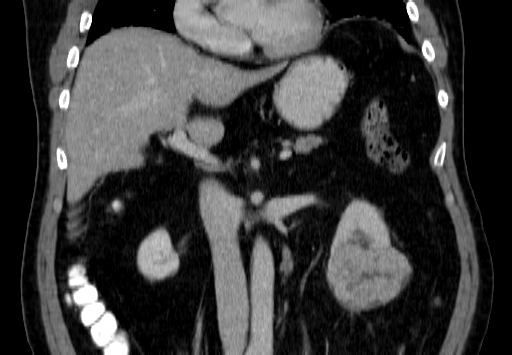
TECHNIQUE: Contrast-enhanced CT (venous phase), coronal reformat, soft-tissue window.
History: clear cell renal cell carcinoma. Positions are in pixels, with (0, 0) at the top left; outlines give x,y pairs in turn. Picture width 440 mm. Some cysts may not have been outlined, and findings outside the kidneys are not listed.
FINDINGS:
1. The picture shows the right kidney, 46 × 37 mm; outline (162,227,178,254,179,264,172,275,164,278,147,278,138,267,137,253,143,239).
2. The picture shows the left kidney, outline (356,198,368,201,380,210,388,227,391,246,372,243,358,229,342,246,331,252,330,250,340,215,350,201).
3. The picture shows a left renal mass, 75 × 70 mm; outline (359,230,372,244,393,247,403,253,412,269,408,281,394,298,383,305,352,313,333,295,326,278,326,269,330,253,346,243).